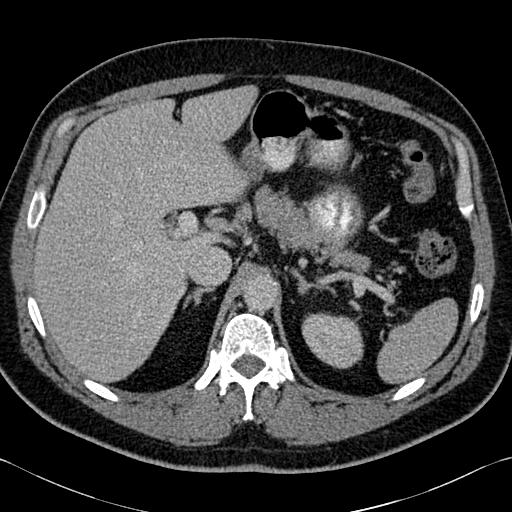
Axial slice of a contrast-enhanced CT, soft-tissue window.
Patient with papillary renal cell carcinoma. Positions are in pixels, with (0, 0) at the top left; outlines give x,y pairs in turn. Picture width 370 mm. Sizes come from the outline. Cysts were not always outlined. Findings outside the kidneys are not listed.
Left kidney: 51 × 37 mm; outline (322,312,336,317,341,315,355,321,362,340,361,359,346,367,333,366,319,359,310,350,302,334,306,315).